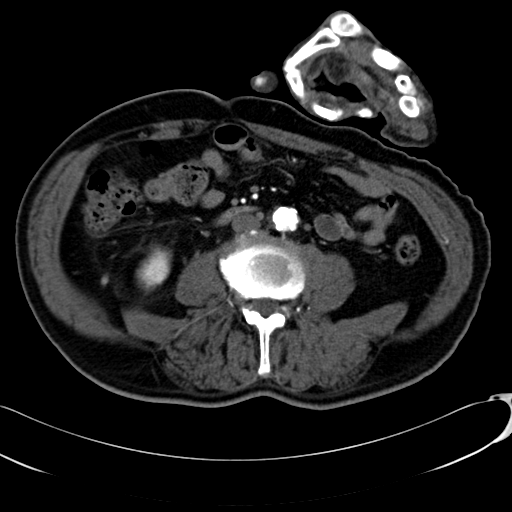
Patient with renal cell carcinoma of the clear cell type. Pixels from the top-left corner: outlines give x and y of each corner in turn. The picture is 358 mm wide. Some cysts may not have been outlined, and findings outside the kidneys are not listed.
- Right kidney: 35 × 22 mm; <outline>154 245 170 249 172 258 167 278 151 291 144 291 137 284 135 276 139 262</outline>
Axial slice of a contrast-enhanced CT (arterial phase), soft-tissue window (W 450, L 110).